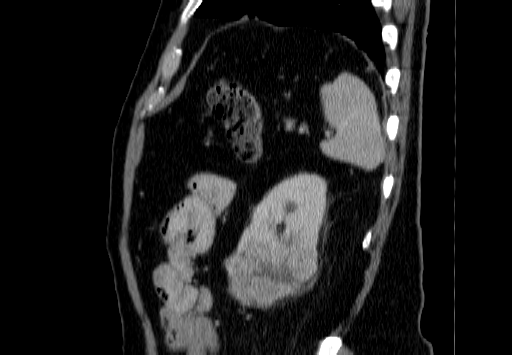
Sagittal reformat of a venous-phase CT, soft-tissue window (W 400, L 90).
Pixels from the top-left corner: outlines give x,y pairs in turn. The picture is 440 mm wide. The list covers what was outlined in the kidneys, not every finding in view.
| Finding | Details | Position |
|---|---|---|
| Mass in the left kidney | 84 × 55 mm | outline (302,242,316,251,318,255,316,273,309,283,308,289,299,296,278,300,270,307,255,307,240,304,228,290,228,271,223,263,237,250,254,244) |
| Left kidney | 97 mm in long axis | outline (299,172,324,178,326,208,319,227,317,251,302,241,255,243,244,249,237,249,240,236,250,223,252,210,272,186) |
The mass in the left kidney proved to be renal cell carcinoma of the clear cell type.